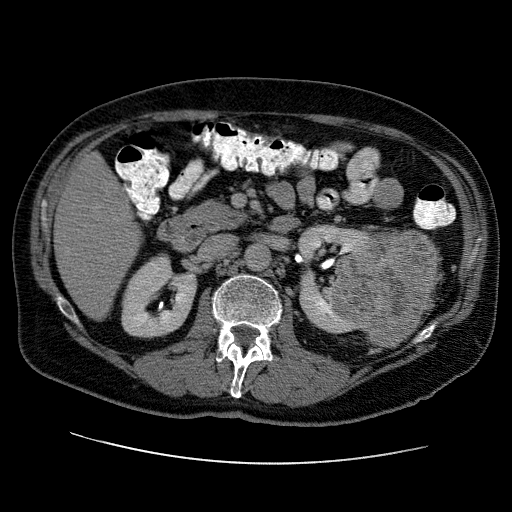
Picture 1: Contrast-enhanced CT (delayed phase), axial slice, soft-tissue window.
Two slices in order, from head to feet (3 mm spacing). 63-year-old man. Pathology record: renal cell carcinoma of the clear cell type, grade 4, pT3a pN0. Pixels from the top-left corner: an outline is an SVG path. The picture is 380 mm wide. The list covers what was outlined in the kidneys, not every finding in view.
The right kidney is seen (66 × 53 mm); outline M165 255L169 259L173 272H187L195 276L196 289L191 307L183 323L174 330L150 338L136 337L127 333L121 323L123 294L128 281L140 266L155 257Z. The left kidney is seen; outline M331 224L358 229L363 232L361 245L339 259L328 294L332 312L354 329L334 333L317 327L307 318L300 305L299 283L302 267L298 254V241L302 232L308 227Z. Tumor in the left kidney: 92 × 78 mm; outline M415 229L429 236L438 248L441 259L440 278L431 293L433 305L422 314L419 324L406 341L392 348L374 345L365 333L335 315L331 309L328 294L336 266L340 258L361 245L363 231Z.
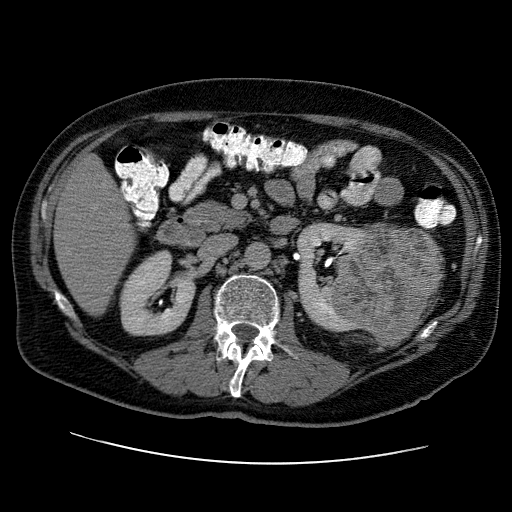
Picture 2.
The picture shows the right kidney, 67 mm in long axis; outline M166 251L171 258L172 274L184 273L193 280L195 290L190 307L181 323L170 331L151 335L132 334L125 330L121 322L119 303L124 283L143 260Z. Left kidney: outline M328 222L360 228V235L347 254L336 261L334 267L331 265L326 268L323 266L326 257L335 254L331 250L330 243H323L320 246L324 253L314 268L318 275L333 276L327 288L329 305L334 314L353 329L333 331L316 324L309 319L300 301L296 244L300 231L312 223Z. The picture shows a tumor in the left kidney, 94 × 87 mm; outline M379 222L427 231L441 247L444 260V274L438 292L432 296L429 305L409 337L392 347L378 344L370 333L354 328L334 313L328 297L329 285L336 275V261L349 252L359 237L361 229Z.